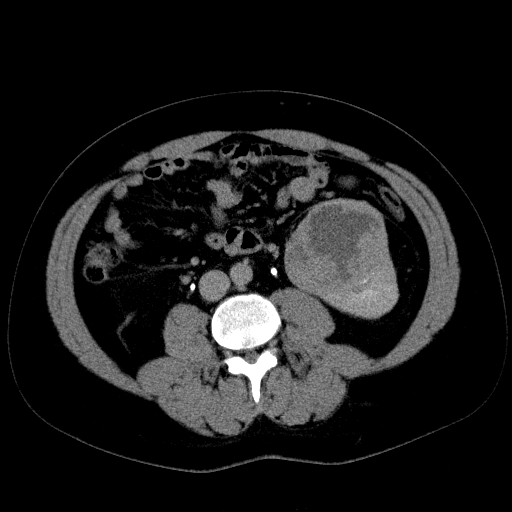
Picture 1: Axial slice of a contrast-enhanced CT (delayed phase), soft-tissue window (W 300, L 70).
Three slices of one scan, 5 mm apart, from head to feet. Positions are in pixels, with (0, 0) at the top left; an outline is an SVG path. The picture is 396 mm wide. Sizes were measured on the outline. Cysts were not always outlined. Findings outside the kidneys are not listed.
| Finding | Details | Position |
|---|---|---|
| Mass in the left kidney | 88 mm in long axis, about 55 HU | outline M338 198L366 201L383 216L392 263L383 277L361 291L326 298L296 286L285 271V244L308 208Z |
| Left kidney | averaging 90 HU | outline M392 264L396 272L398 300L390 311L377 318L351 315L322 299L363 290L380 281Z |
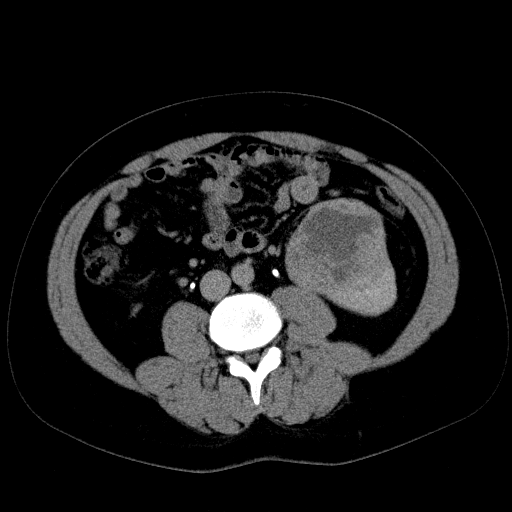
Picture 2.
| Finding | Details | Position |
|---|---|---|
| Mass in the left kidney | 87 × 77 mm, mean 50 HU | outline M337 198L356 199L373 208L382 216L390 262L389 268L378 282L367 288L338 296L326 297L307 291L295 284L286 271V244L309 208L319 202Z |
| Left kidney | about 90 HU | outline M391 263L394 269L397 298L390 309L378 315L367 316L350 311L325 297L363 291L378 282Z |
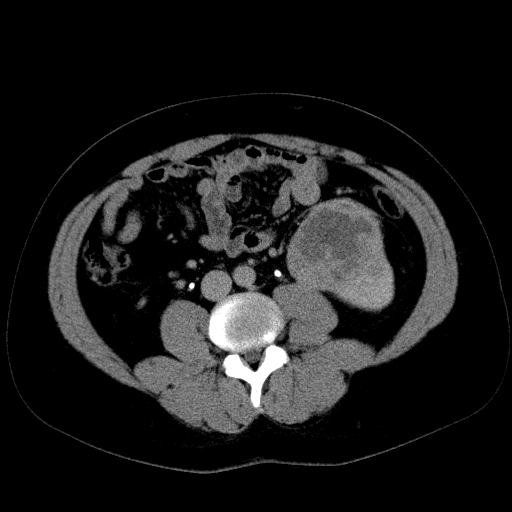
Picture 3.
| Finding | Details | Position |
|---|---|---|
| Mass in the left kidney | 82 × 75 mm, about 50 HU | outline M348 198L377 214L388 262L386 269L373 283L348 293L336 294L304 286L291 276L287 267L286 256L290 240L310 208L321 202Z |
| Left kidney | averaging 90 HU | outline M389 263L392 268L394 295L391 303L380 310H366L341 301L334 294L363 290L384 274Z |
Tissue diagnosis of the mass in the left kidney: clear cell renal cell carcinoma.